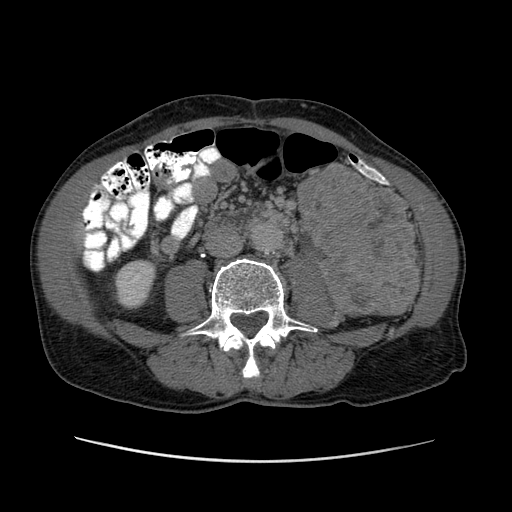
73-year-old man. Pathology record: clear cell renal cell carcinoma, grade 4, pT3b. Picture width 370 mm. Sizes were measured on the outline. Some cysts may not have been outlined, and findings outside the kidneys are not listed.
| Finding | Details |
|---|---|
| Right kidney | 3.8 cm in long axis, about 155 HU |
| Tumor in the left kidney | 12.2 × 7.8 cm, mean 80 HU |
Contrast-enhanced CT (delayed phase), axial slice, soft-tissue window (W 450, L 110).